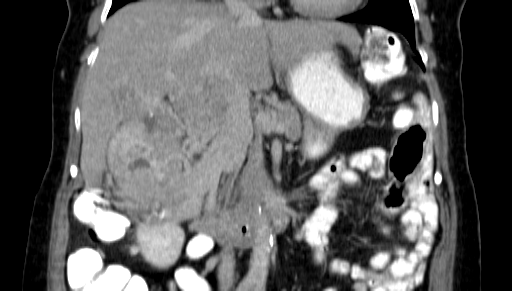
TECHNIQUE: Coronal reformat of a contrast-enhanced CT (delayed phase), soft-tissue window.
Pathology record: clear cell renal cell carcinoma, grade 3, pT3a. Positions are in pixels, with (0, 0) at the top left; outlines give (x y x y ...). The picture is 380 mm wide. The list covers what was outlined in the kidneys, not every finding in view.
FINDINGS:
1. The right kidney is seen (40 × 37 mm); outline (144 220 160 222 163 220 172 220 179 224 183 230 184 238 178 258 166 268 157 268 141 257 135 234 139 222).
2. A tumor in the right kidney is seen (127 mm in long axis); outline (204 75 216 75 236 85 235 100 219 129 206 142 194 148 192 159 185 168 184 195 169 211 168 218 150 221 119 209 114 203 113 178 107 160 109 143 118 128 128 121 142 120 157 99 166 99 171 104 172 95 180 85 189 84).